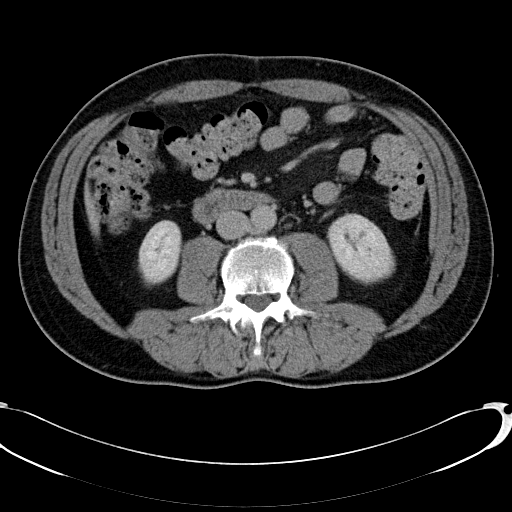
Contrast-enhanced CT (delayed phase), axial slice, soft-tissue window (W 360, L 60).
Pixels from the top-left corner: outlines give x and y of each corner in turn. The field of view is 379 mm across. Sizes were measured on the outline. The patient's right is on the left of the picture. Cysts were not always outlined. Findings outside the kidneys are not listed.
- Right kidney: 52 × 31 mm, averaging 135 HU; <outline>163 220 172 221 179 228 181 238 176 269 164 282 147 286 138 270 139 248 153 224</outline>
- Left kidney: 59 mm in long axis, about 125 HU; <outline>354 213 374 222 385 236 394 256 395 266 391 276 378 282 364 284 344 274 328 243 327 231 331 222 344 214</outline>